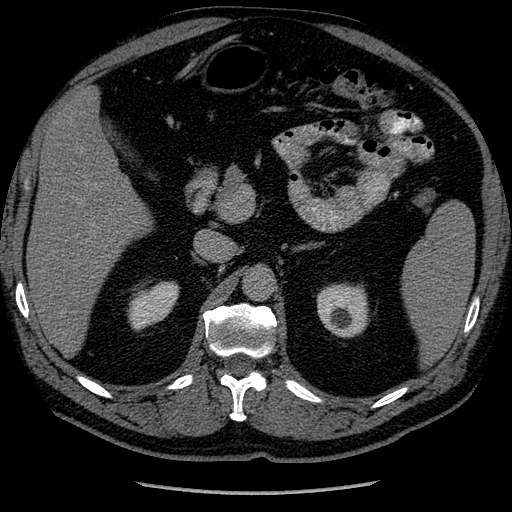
Picture 1: Axial slice of a delayed-phase CT, soft-tissue window (W 450, L 110).
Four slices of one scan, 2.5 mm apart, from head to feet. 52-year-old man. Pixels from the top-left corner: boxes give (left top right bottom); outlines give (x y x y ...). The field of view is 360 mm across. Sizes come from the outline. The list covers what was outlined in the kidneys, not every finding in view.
- Right kidney: 47 mm in long axis; outline (160 279 175 280 180 288 170 314 141 331 131 330 126 314 130 288 146 280 149 280 148 287)
- Left renal cyst (no. 1): 17 × 15 mm; outline (335 307 347 308 352 318 351 324 343 329 339 329 331 323 330 315)
- Left kidney: 43 × 40 mm; outline (333 283 364 285 369 320 362 334 347 338 326 330 317 310 317 294 320 288)
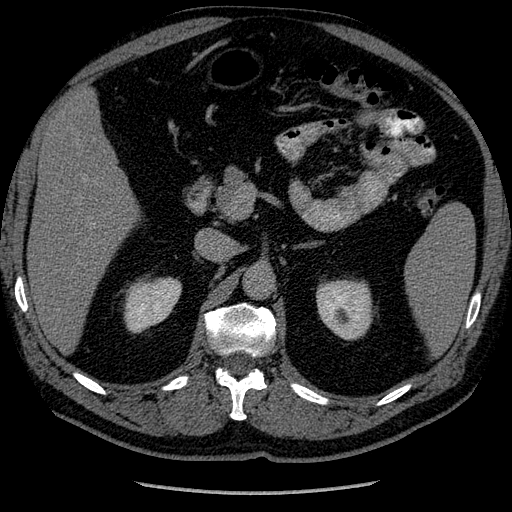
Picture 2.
- Right kidney: 52 mm in long axis; outline (146 275 152 278 178 277 181 291 171 314 140 333 127 331 123 318 123 291 127 284)
- Outer part of the left renal cyst (no. 1): 12 × 9 mm; outline (337 308 342 308 346 310 349 319 348 322 338 323 335 317 335 312)
- Left kidney: 49 × 41 mm; outline (322 280 365 280 370 290 373 314 363 337 344 339 328 329 321 321 316 292)
- Edge of the left renal cyst (no. 2): 7 × 4 mm; box (348 276 356 281)
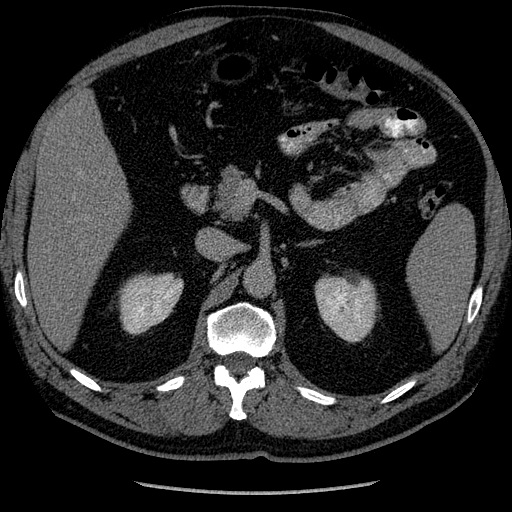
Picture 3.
- Right kidney: 55 × 39 mm; outline (143 272 171 272 179 275 183 287 170 316 143 333 133 335 125 332 119 320 117 292 123 282 132 275)
- Left kidney: 54 mm in long axis; outline (323 275 343 276 347 283 355 287 361 278 360 276 364 276 373 284 379 307 370 332 362 340 352 342 343 339 324 324 315 294 315 285)
- Left renal cyst (no. 2): 13 mm in long axis; outline (346 272 358 272 361 277 356 286 347 283 344 276)
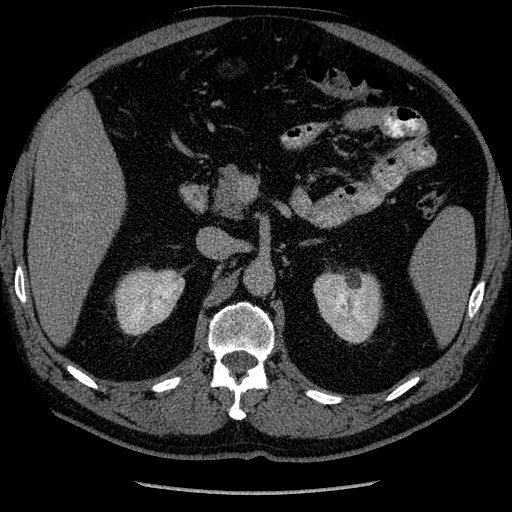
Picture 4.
- Right kidney: 60 × 44 mm; outline (145 264 155 270 171 268 181 272 185 286 170 316 141 335 128 335 120 330 111 297 119 276)
- Left kidney: 58 × 48 mm; outline (325 271 343 271 344 282 353 290 362 287 359 271 370 272 377 277 381 285 383 313 369 340 357 343 344 340 323 319 312 290 316 276)
- Left renal cyst (no. 2): 17 mm in long axis; outline (351 269 358 269 361 277 361 287 356 289 348 288 344 282 344 271)